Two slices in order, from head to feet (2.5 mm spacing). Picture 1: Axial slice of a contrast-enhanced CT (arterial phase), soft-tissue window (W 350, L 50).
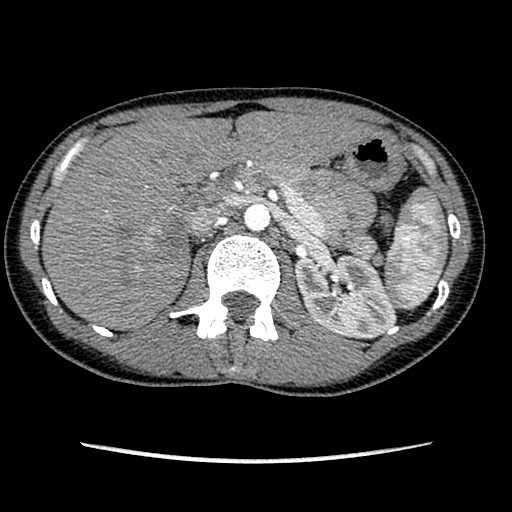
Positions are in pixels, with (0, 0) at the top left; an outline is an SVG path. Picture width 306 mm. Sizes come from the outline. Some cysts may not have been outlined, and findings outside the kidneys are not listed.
Left kidney: 69 mm in long axis; outline M341 256H352L368 262L377 272L384 293L392 306L395 316L394 323L383 333L372 338H355L354 336L337 334L326 329L312 318L306 308L303 297L297 285L295 271L296 261L302 257H308L320 265L325 262H334Z.
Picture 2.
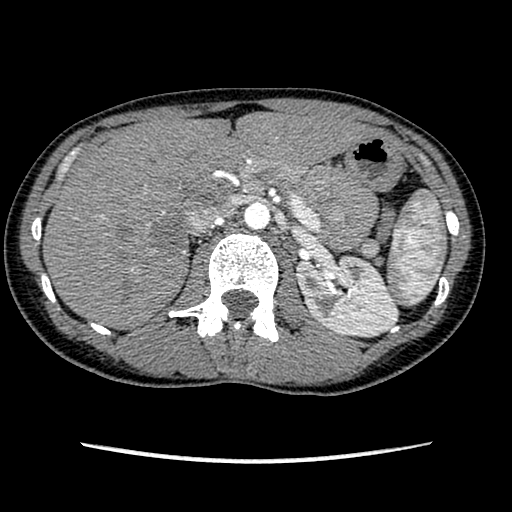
The left kidney is seen (69 × 46 mm); outline M352 256L369 262L382 277L386 289L397 306V321L389 329L373 336L339 334L326 328L310 313L296 275L299 262L309 261L322 267L327 263L336 262L342 257Z.